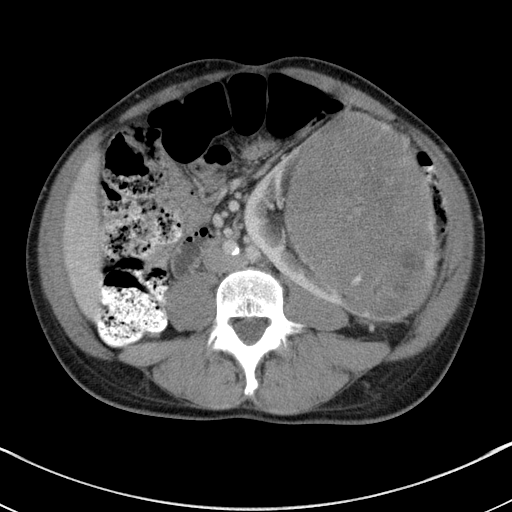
Picture 1: Contrast-enhanced CT (venous phase), axial slice, soft-tissue window.
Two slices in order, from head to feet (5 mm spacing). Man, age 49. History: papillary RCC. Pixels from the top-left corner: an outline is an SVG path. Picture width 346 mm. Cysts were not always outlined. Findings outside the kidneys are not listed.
[{"finding": "left kidney", "outline": "M282 161L285 162L281 187L287 241L316 283L332 296L331 301L304 289L279 272L246 232L244 210L247 199L256 183Z"}, {"finding": "mass in the left kidney", "details": "145 mm in long axis", "outline": "M347 113L370 116L406 136L414 154V161L431 189L438 245L434 280L423 305L417 311L394 322L374 321L355 315L341 304L332 301V295L316 282L288 241L284 221L285 196L282 187L285 165L288 161L297 158L301 146L312 135Z"}]
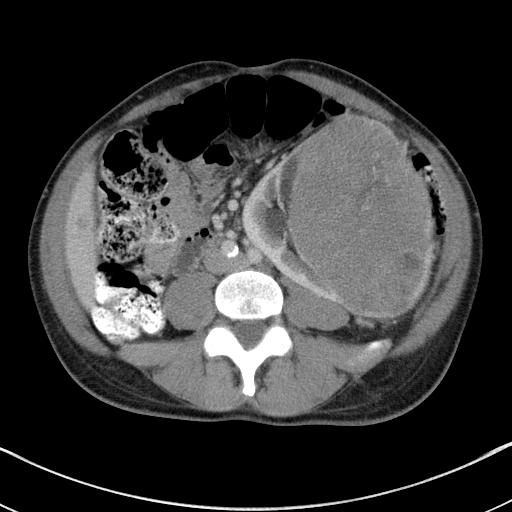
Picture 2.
[{"finding": "left kidney", "outline": "M283 160L280 191L286 205L285 223L291 244L316 283L332 299L318 295L284 275L245 233L242 213L247 197L263 175Z"}, {"finding": "mass in the left kidney", "details": "141 × 98 mm", "outline": "M343 115H356L372 120L391 131L403 144L413 169L421 174L430 197L434 259L430 280L412 309L395 317L377 319L354 314L333 300L332 296L316 283L309 269L298 256L287 228V204L281 191L283 165L297 152L304 140Z"}]